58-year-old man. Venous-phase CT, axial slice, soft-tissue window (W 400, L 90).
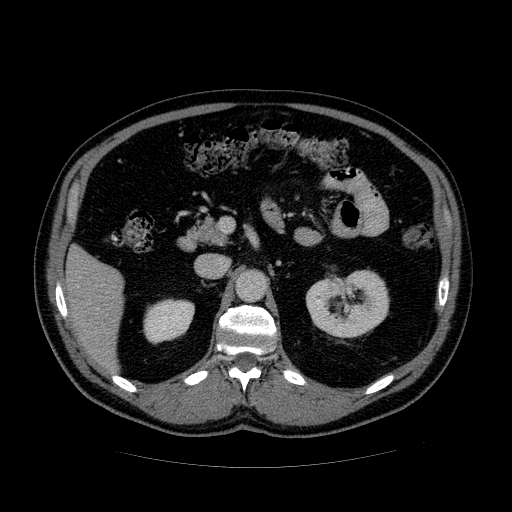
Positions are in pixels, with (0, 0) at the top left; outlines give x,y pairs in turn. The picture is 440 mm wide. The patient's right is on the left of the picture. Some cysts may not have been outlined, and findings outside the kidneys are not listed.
FINDINGS:
1. Right kidney: 51 mm in long axis, mean 155 HU; outline (170,298,186,299,194,303,193,317,188,330,181,336,155,344,145,337,142,331,143,319,148,305).
2. The left kidney is seen (73 mm in long axis); outline (359,270,377,273,385,283,389,302,386,318,372,330,356,337,341,338,313,325,306,306,306,293,313,283,332,274,344,278).